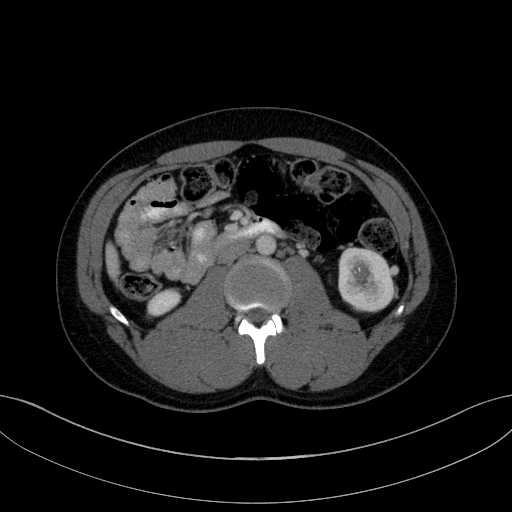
Picture 1: Axial slice of a contrast-enhanced CT (venous phase), soft-tissue window (W 450, L 110), mean of 3 thin slices.
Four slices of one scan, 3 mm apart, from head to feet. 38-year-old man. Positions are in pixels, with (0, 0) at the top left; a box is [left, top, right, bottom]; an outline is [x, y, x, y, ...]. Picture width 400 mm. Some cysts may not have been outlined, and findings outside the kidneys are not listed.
Right kidney: 32 mm in long axis, averaging 190 HU; outline [171, 288, 176, 289, 180, 293, 180, 301, 172, 309, 159, 316, 150, 317, 147, 316, 147, 303, 156, 293]. Left kidney: 56 mm in long axis; outline [347, 248, 372, 250, 379, 252, 387, 261, 396, 291, 393, 300, 384, 308, 374, 312, 358, 311, 342, 299, 337, 285, 338, 263, 342, 252].
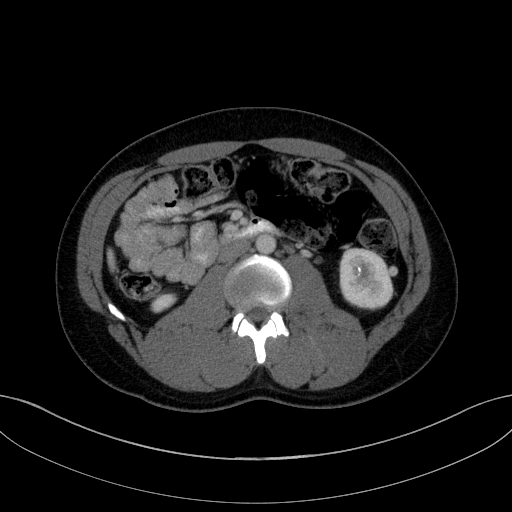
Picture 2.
The right kidney is seen (23 × 13 mm, averaging 165 HU); outline [158, 294, 176, 294, 177, 299, 168, 308, 156, 313, 151, 311, 151, 302]. The left kidney is seen (53 mm in long axis, about 165 HU); outline [351, 248, 362, 248, 383, 257, 394, 290, 392, 299, 384, 306, 375, 309, 359, 308, 344, 299, 339, 285, 339, 264, 344, 251].
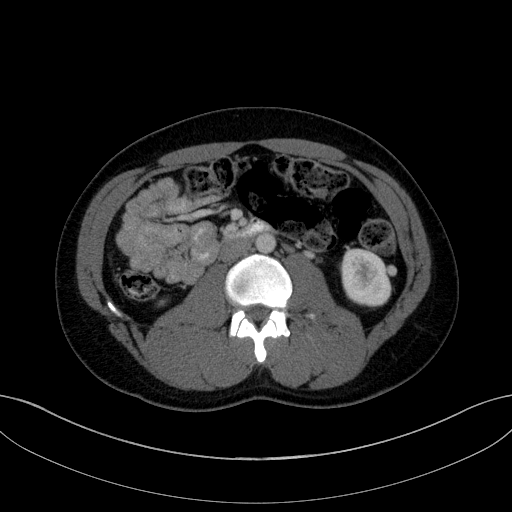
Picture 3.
The picture shows the right kidney, 7 × 4 mm; box [158, 300, 165, 305]. Left kidney: 51 mm in long axis, averaging 175 HU; outline [356, 248, 370, 251, 382, 259, 392, 287, 391, 295, 385, 303, 378, 306, 367, 306, 355, 303, 346, 296, 340, 268, 343, 256, 349, 249].
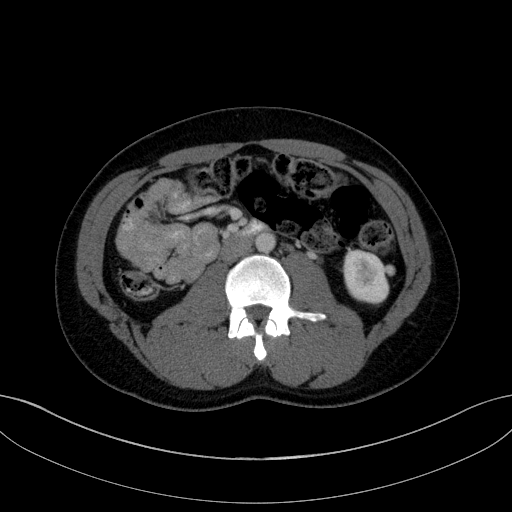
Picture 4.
The left kidney is seen (48 mm in long axis, about 175 HU); outline [351, 250, 371, 252, 381, 259, 389, 285, 386, 299, 374, 304, 349, 296, 342, 270, 347, 252].